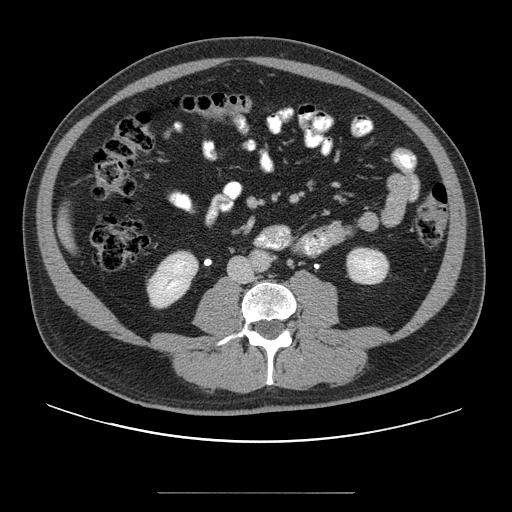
Axial slice of a contrast-enhanced CT, soft-tissue window (W 400, L 40).
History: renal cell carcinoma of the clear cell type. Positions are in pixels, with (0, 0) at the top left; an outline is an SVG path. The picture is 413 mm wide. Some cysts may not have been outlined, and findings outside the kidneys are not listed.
- Right kidney: 54 mm in long axis, averaging 155 HU; outline M178 250L189 251L197 259L198 268L189 289L167 307L153 308L146 290L148 278L169 254Z
- Left kidney: 37 × 33 mm, about 155 HU; outline M361 246L377 249L383 253L389 263V270L384 280L376 284H360L352 282L346 269V257L348 252L353 248Z